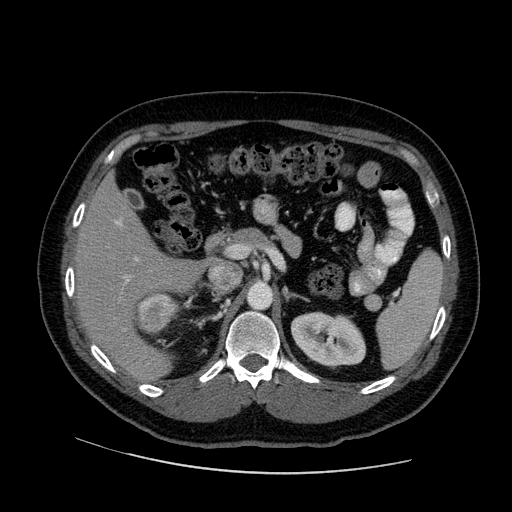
Picture 1: Contrast-enhanced CT, axial slice, soft-tissue window (W 450, L 110).
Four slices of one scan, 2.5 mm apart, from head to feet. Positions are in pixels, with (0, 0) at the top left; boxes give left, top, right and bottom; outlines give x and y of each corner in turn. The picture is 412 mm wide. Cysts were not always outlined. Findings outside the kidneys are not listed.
The picture shows the right kidney (part 1 of 2), <box>144 324 151 330</box>. Right kidney (part 2 of 2): mean 145 HU; <outline>149 295 171 295 179 306 170 322 156 333 161 319 160 311 150 310 140 325 142 329 149 333 144 332 139 328 137 309 139 302</outline>. The picture shows the outer part of the region outlined for the tumor in the right kidney, <outline>153 310 159 311 160 320 156 333 150 333 142 329 140 325 141 321 144 320 146 314</outline>. Left kidney: 65 × 43 mm, mean 160 HU; <outline>312 312 320 312 333 317 344 316 355 324 363 338 363 359 359 363 327 365 312 360 295 344 291 333 291 323 297 316</outline>.
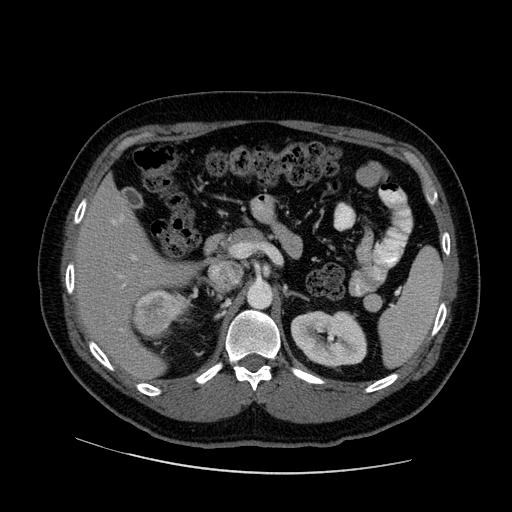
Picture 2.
The picture shows the outer part of the region outlined for the tumor in the right kidney, <outline>150 304 163 304 167 310 168 320 162 334 156 337 142 335 133 324 134 317 141 313 142 309</outline>. The picture shows the right kidney, about 150 HU; <outline>154 290 179 293 185 295 187 300 185 311 172 322 163 333 169 321 169 314 163 304 150 303 133 319 136 300</outline>. Left kidney: 65 mm in long axis, mean 165 HU; <outline>313 311 321 311 330 315 339 311 349 313 363 332 366 349 363 359 358 363 334 366 312 361 296 345 291 334 292 320 298 315</outline>.
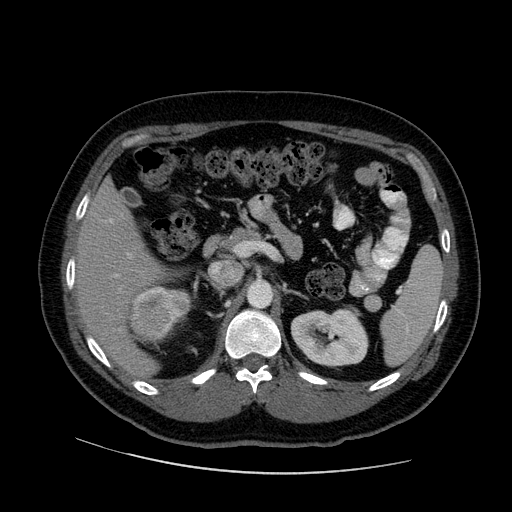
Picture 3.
The edge of the region outlined for the tumor in the right kidney is seen; <outline>164 297 169 301 171 309 171 322 168 334 158 341 145 343 139 341 131 332 129 320 131 311 146 300</outline>. The picture shows the right kidney, mean 140 HU; <outline>160 285 184 288 193 296 187 313 170 331 172 310 166 298 146 299 131 310 134 296 149 287</outline>. Left kidney: 65 × 50 mm, averaging 170 HU; <outline>337 309 349 309 362 323 367 337 363 359 358 363 333 366 310 360 295 343 291 334 292 320 311 311 320 310 330 314</outline>.
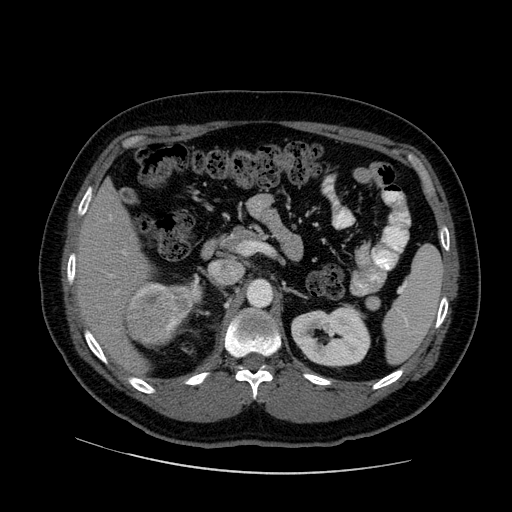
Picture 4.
Outer part of the region outlined for the tumor in the right kidney: <outline>167 293 171 295 179 310 171 339 163 345 146 346 132 339 126 324 128 306 144 295</outline>. The right kidney is seen (averaging 135 HU); <outline>196 279 202 289 200 302 174 331 180 310 171 295 144 294 128 306 131 295 149 282 169 285</outline>. Left kidney: 66 × 49 mm, about 180 HU; <outline>339 308 356 310 369 337 369 346 361 361 334 366 315 363 295 343 291 324 295 317 316 310 328 313</outline>.